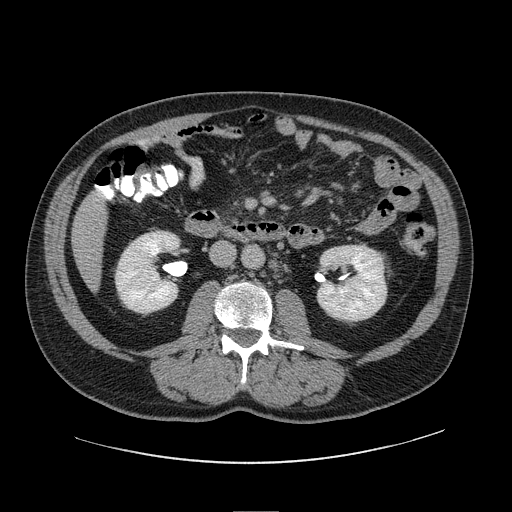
Picture 1: Axial slice of a delayed-phase CT, soft-tissue window (W 400, L 50).
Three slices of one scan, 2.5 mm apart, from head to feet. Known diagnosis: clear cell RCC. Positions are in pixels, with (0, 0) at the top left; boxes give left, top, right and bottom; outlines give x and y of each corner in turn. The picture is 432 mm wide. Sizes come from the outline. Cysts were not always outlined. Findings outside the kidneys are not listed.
The right kidney is seen (76 × 60 mm, averaging 180 HU); <outline>156 229 169 231 179 237 182 252 178 256 162 253 156 263 159 266 173 260 183 260 183 274 176 282 179 289 177 299 167 307 147 315 124 307 118 298 114 277 122 252 140 235</outline>. The picture shows the left kidney, 70 mm in long axis, mean 150 HU; <outline>365 244 380 252 385 268 387 298 385 304 371 317 352 323 342 322 326 315 316 300 319 285 316 280 316 271 319 258 324 250 333 246</outline>. The outer part of the mass in the middle part of the left kidney is seen (10 × 4 mm); <box>381 253 386 263</box>.
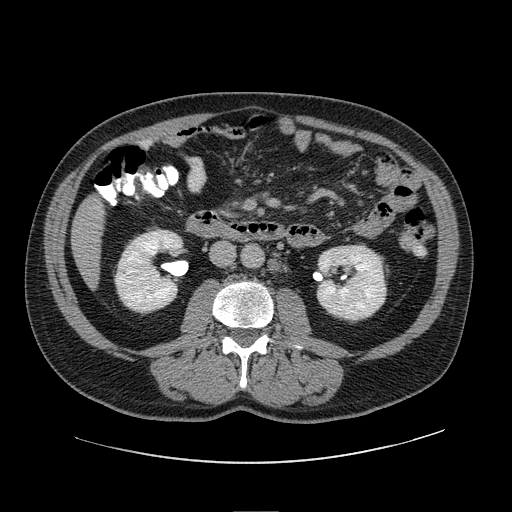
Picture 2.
The right kidney is seen (76 × 59 mm, about 175 HU); <outline>160 228 170 230 181 236 184 251 176 257 167 252 159 252 156 255 153 263 157 267 164 261 184 260 176 297 165 306 146 313 124 306 116 292 114 277 125 246 136 236 149 230</outline>. The left kidney is seen (68 × 66 mm, mean 145 HU); <outline>362 244 382 258 387 293 383 305 373 315 353 322 327 313 316 297 316 265 319 254 332 247</outline>.
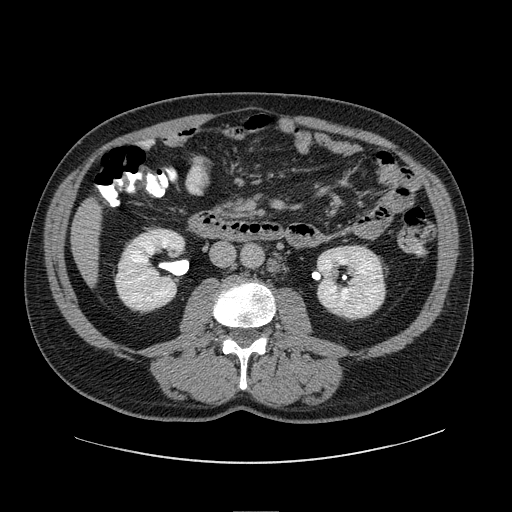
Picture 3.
Right kidney: 76 × 56 mm, mean 170 HU; <outline>148 229 171 229 182 236 185 244 184 252 179 256 183 260 175 295 163 306 150 311 132 310 119 298 114 280 124 247 134 237</outline>. Left kidney: 68 × 63 mm, about 145 HU; <outline>356 244 365 246 379 256 386 291 383 302 375 311 365 317 351 320 329 312 317 298 316 261 318 255 327 249</outline>.